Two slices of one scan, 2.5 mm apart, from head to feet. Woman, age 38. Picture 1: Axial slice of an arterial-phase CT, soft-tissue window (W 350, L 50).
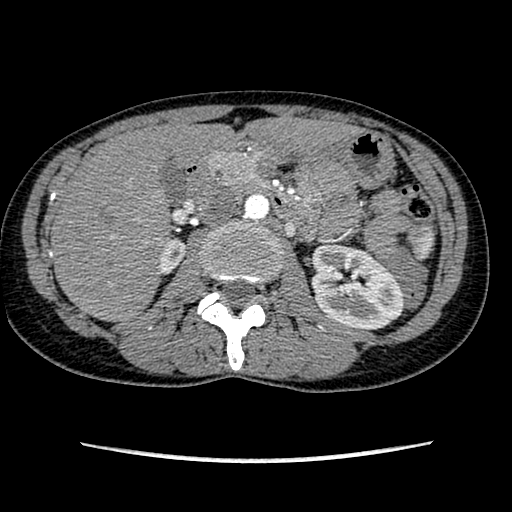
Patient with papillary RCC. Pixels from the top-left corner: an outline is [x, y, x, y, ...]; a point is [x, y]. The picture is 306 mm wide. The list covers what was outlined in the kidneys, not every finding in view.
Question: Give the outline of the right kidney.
Answer: Outline [172, 237, 180, 238, 185, 246, 185, 252, 182, 259, 168, 274, 164, 275, 159, 274, 157, 268, 158, 256, 164, 243], 2.5 cm in long axis, mean 125 HU.
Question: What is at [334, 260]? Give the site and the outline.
Answer: Left kidney, 6.4 × 4.4 cm; outline [323, 245, 339, 245, 357, 248, 368, 253, 397, 282, 402, 295, 402, 309, 399, 315, 389, 323, 374, 329, 354, 328, 330, 318, 317, 304, 311, 281, 315, 271, 312, 256, 316, 247].
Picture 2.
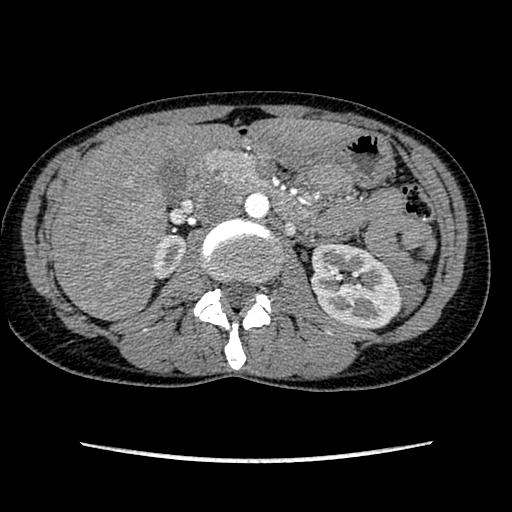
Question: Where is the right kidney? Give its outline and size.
Answer: Outline [169, 233, 176, 233, 185, 241, 185, 252, 171, 275, 158, 279, 154, 276, 152, 266, 155, 246, 163, 236], 3.0 × 1.8 cm, mean 115 HU.
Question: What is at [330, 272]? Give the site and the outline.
Answer: Left kidney, 6.3 cm in long axis; outline [334, 243, 357, 247, 382, 263, 397, 285, 400, 304, 397, 314, 378, 328, 362, 328, 342, 323, 326, 314, 311, 283, 314, 273, 311, 258, 316, 246].